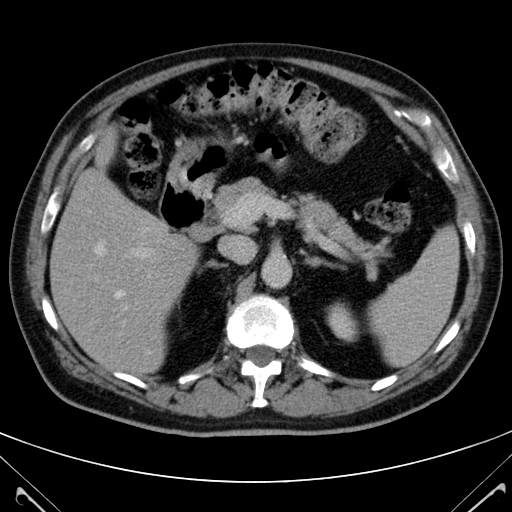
Picture 1: Venous-phase CT, axial slice, soft-tissue window.
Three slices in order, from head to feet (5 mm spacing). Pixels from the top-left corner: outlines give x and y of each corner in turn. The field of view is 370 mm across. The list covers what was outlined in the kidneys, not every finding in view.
[{"finding": "left kidney", "details": "31 mm in long axis", "outline": "<outline>338 302 344 303 349 308 358 323 359 332 356 339 348 341 339 338 333 334 326 320 327 309 329 305</outline>"}]
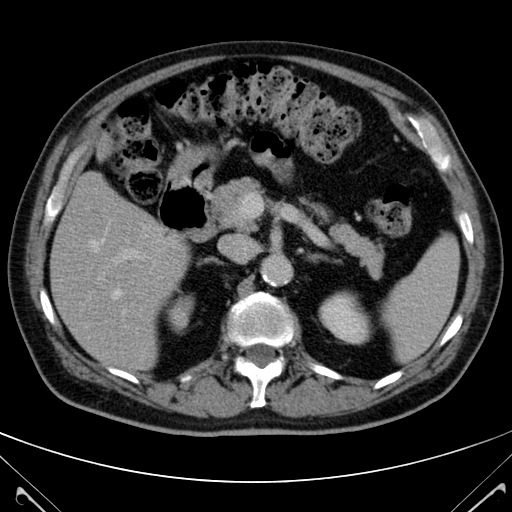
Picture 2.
[{"finding": "right kidney", "details": "30 mm in long axis", "outline": "<outline>184 295 191 295 193 297 194 303 188 324 183 332 179 333 175 332 171 329 169 325 166 311 175 298</outline>"}, {"finding": "left kidney", "details": "44 × 33 mm", "outline": "<outline>340 291 356 294 371 322 371 336 361 344 345 343 337 338 322 325 319 318 319 308 325 299</outline>"}]
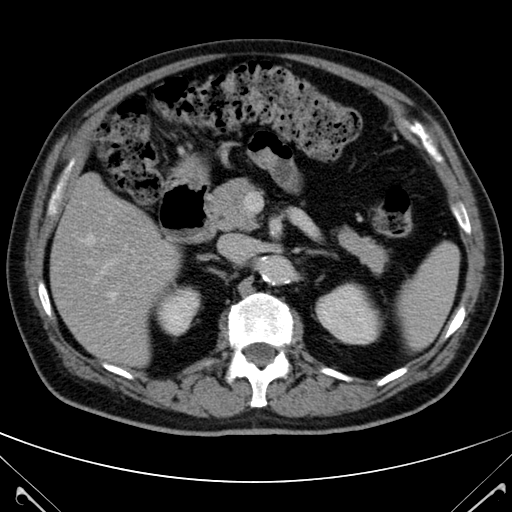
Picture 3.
[{"finding": "right kidney", "details": "38 mm in long axis", "outline": "<outline>178 286 190 286 198 292 200 296 199 307 191 325 186 332 180 335 169 334 165 332 158 323 156 315 157 306 161 299 173 288</outline>"}, {"finding": "left kidney", "details": "52 × 42 mm", "outline": "<outline>342 284 361 285 379 311 382 325 377 338 363 345 347 344 337 339 317 318 315 304 319 297</outline>"}]